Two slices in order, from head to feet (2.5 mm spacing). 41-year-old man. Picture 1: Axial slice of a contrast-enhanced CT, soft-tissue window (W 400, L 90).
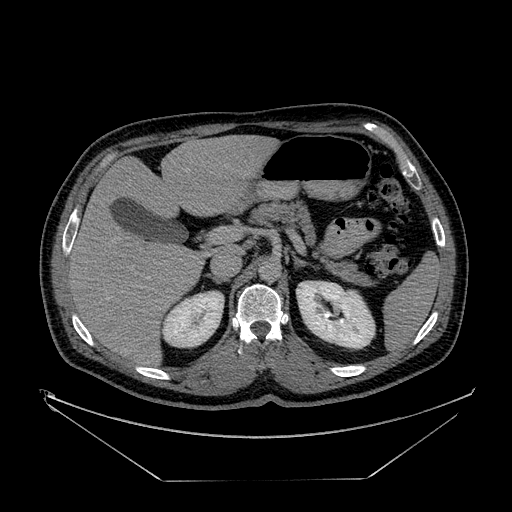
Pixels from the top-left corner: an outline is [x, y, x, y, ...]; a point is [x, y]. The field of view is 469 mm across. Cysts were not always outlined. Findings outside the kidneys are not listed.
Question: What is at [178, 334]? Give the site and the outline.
Answer: Right kidney, 6.9 cm in long axis, mean 165 HU; outline [215, 290, 223, 293, 223, 312, 219, 326, 207, 341, 191, 348, 175, 347, 165, 342, 162, 333, 163, 322, 174, 305, 200, 292].
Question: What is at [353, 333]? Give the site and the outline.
Answer: Left kidney, 8.6 cm in long axis, mean 165 HU; outline [306, 280, 323, 280, 358, 290, 375, 324, 375, 334, 369, 345, 355, 350, 324, 341, 310, 332, 301, 318, 296, 299, 298, 283].
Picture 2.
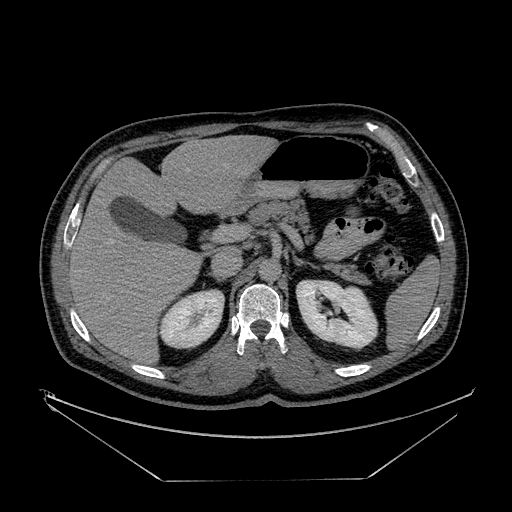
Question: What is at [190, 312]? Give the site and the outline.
Answer: Right kidney, 7.1 × 4.5 cm, about 160 HU; outline [216, 289, 223, 292, 223, 312, 219, 326, 206, 341, 191, 348, 179, 349, 165, 344, 160, 332, 161, 320, 174, 303, 194, 292].
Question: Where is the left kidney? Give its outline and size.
Answer: Outline [305, 279, 332, 281, 342, 287, 358, 287, 368, 299, 377, 320, 377, 336, 368, 345, 358, 349, 319, 338, 301, 318, 296, 300, 296, 285], 8.8 cm in long axis.